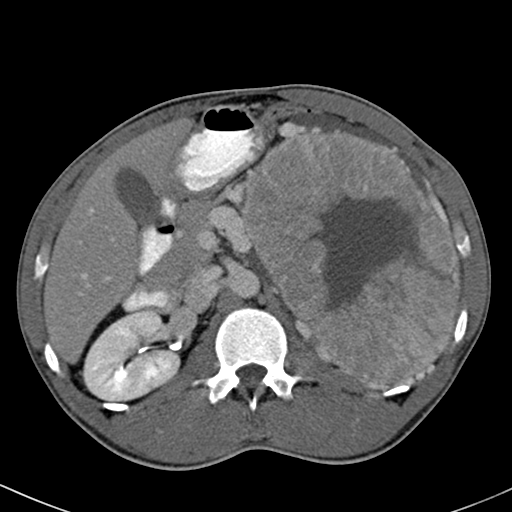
Picture 1: Axial slice of a contrast-enhanced CT, soft-tissue window (W 450, L 110).
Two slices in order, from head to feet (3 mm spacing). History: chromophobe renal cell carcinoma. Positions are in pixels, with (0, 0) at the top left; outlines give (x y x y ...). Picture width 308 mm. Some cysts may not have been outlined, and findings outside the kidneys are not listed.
Right kidney: 6.3 × 5.0 cm; outline (141 310 153 310 166 324 178 349 180 366 166 383 139 398 114 402 96 397 86 389 82 376 83 363 93 341 117 319). The picture shows the region outlined for the mass in the left kidney, outline (310 130 348 133 368 144 369 147 364 150 359 149 358 157 367 169 363 177 370 187 387 192 394 189 400 194 412 193 449 227 458 259 459 292 448 343 425 372 404 382 379 385 345 372 330 362 308 329 284 304 277 285 255 252 243 214 248 178 275 144).
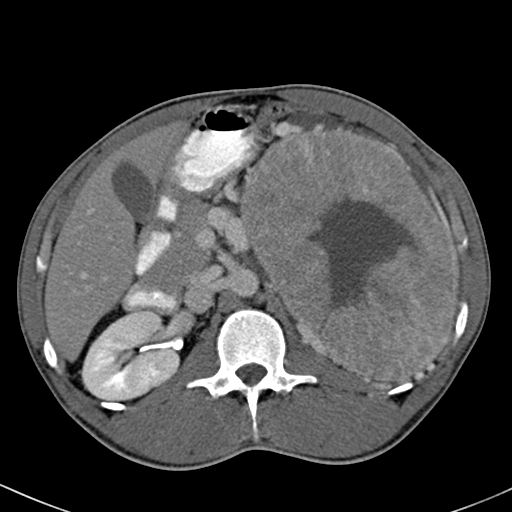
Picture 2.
The right kidney is seen (6.4 × 4.8 cm); outline (150 310 161 315 180 356 176 373 148 392 129 400 100 399 88 392 82 382 81 370 92 340 123 315). Region outlined for the mass in the left kidney: outline (316 127 329 130 341 128 354 133 373 146 361 148 360 152 363 161 367 164 362 174 365 185 372 189 373 192 394 192 402 196 415 193 427 203 437 217 449 229 458 261 458 288 448 342 427 368 419 371 412 377 400 382 374 382 365 380 333 362 323 354 316 336 289 314 255 256 241 214 244 177 248 169 258 161 270 144 293 131 312 130).